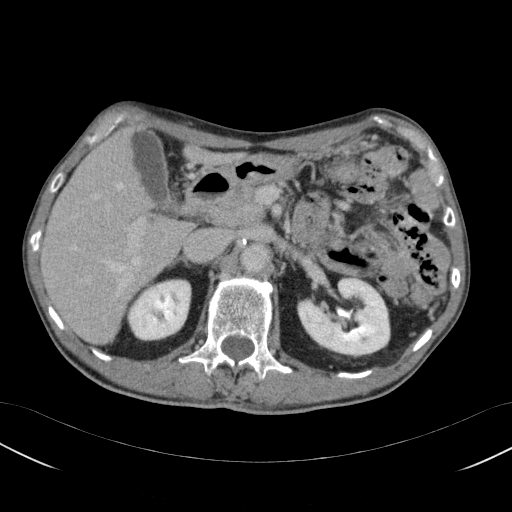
Picture 1: Contrast-enhanced CT, axial slice, soft-tissue window (W 400, L 50).
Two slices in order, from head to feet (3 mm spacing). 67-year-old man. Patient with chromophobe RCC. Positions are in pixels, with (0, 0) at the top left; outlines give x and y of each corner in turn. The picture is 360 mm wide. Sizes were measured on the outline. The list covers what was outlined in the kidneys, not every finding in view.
FINDINGS:
1. The right kidney is seen (5.4 × 3.8 cm, averaging 160 HU); <outline>166 279 187 280 191 288 187 318 180 330 155 340 142 340 135 337 127 316 129 307 139 293</outline>.
2. Left kidney: 7.0 × 5.5 cm; <outline>344 277 364 280 380 293 388 312 389 339 384 348 359 356 328 350 320 347 305 332 296 307 301 300 314 296 317 302 324 300 331 311 338 305 344 308 351 306 352 303 339 302 327 294 326 289 329 287 336 288 337 282</outline>.
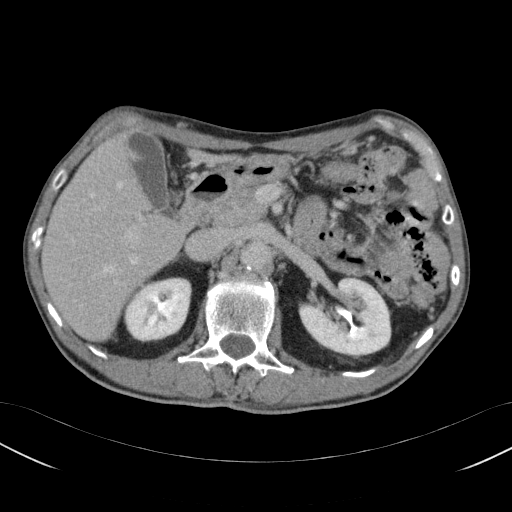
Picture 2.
FINDINGS:
1. The right kidney is seen (5.6 cm in long axis, mean 160 HU); <outline>165 278 188 279 191 287 189 307 178 332 161 339 146 341 136 339 129 334 124 314 135 291</outline>.
2. The picture shows the left kidney, 6.8 × 5.4 cm; <outline>342 278 361 279 381 294 388 309 390 336 387 345 372 353 357 356 328 349 306 331 299 313 300 304 322 298 327 304 339 304 328 289</outline>.